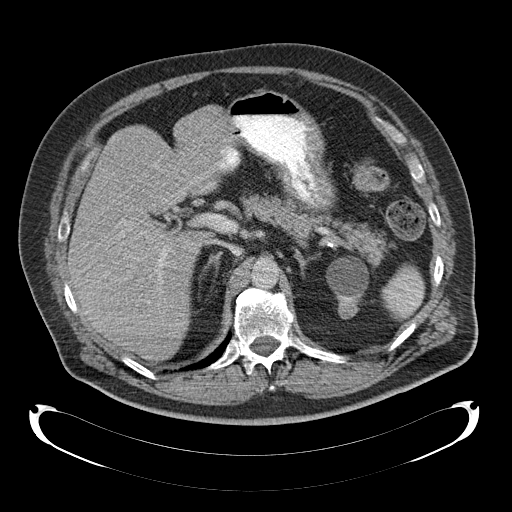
Picture 1: Axial slice of a contrast-enhanced CT (venous phase), soft-tissue window.
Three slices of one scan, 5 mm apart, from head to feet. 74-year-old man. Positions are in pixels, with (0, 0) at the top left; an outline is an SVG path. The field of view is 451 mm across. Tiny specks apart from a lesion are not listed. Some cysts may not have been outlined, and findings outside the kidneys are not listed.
- Left kidney: outline M363 294L358 309L352 300H341L338 305L336 295L352 299Z
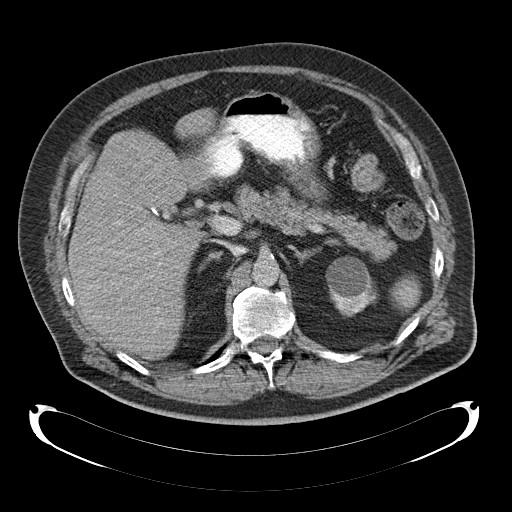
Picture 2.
- Left kidney: outline M370 278L376 294L375 300L361 311L355 313L351 303H343L339 310L330 298L331 290L346 299L360 296L366 289Z
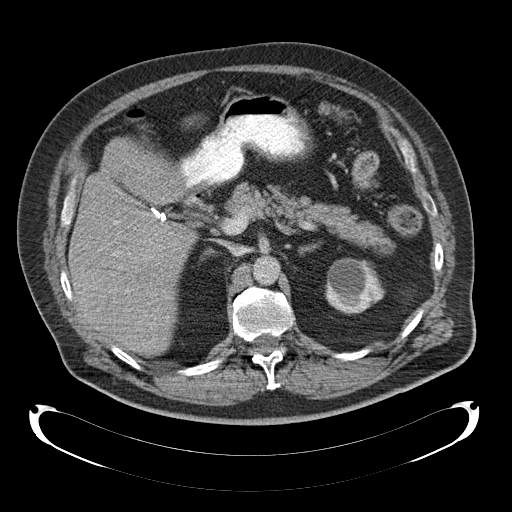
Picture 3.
- Left kidney: outline M360 261H369L384 290L381 299L362 312H341L330 306L324 294L327 281L341 298L358 297L366 284V273Z